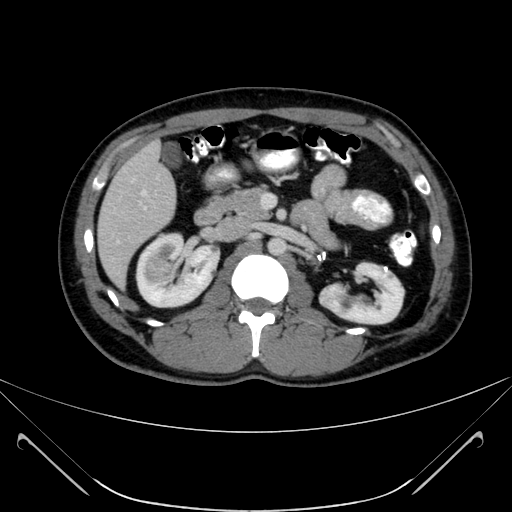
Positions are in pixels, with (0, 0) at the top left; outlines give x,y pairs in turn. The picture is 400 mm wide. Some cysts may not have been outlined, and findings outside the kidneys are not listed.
- Right renal mass: 32 mm in long axis; outline (164,245,168,245,170,251,167,258,174,266,174,274,168,281,156,284,146,278,145,264,149,256,159,251)
- Right kidney: outline (179,232,188,244,210,245,210,251,220,251,216,270,210,272,212,279,195,299,176,307,158,307,140,295,135,278,138,257,161,233)
- Left kidney: 67 × 49 mm; outline (361,262,370,262,387,268,399,279,404,291,402,304,396,318,390,322,379,324,356,323,343,319,321,305,319,295,327,285,340,282,348,283,350,295,362,294,373,299,372,290,376,286,372,280,356,283,352,275,355,266)
Tissue diagnosis of the right renal mass: clear cell RCC.
Contrast-enhanced CT (venous phase), axial slice, soft-tissue window (W 360, L 60).